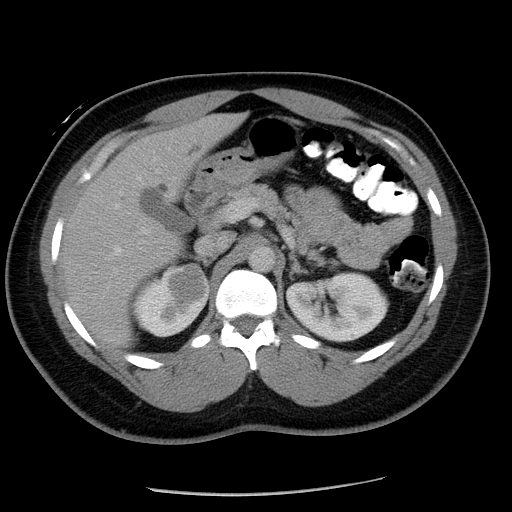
Picture 1: Axial slice of a venous-phase CT, soft-tissue window (W 360, L 60).
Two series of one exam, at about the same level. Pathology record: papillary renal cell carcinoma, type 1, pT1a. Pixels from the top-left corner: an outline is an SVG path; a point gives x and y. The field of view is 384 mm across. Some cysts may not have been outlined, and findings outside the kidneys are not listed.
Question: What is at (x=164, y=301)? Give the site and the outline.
Answer: Right kidney, averaging 130 HU; outline M183 265L170 275L167 281L171 293L177 300L194 301L201 297L207 278L206 303L184 330L162 337L138 326L133 311L136 296L149 280L160 276L168 267Z.
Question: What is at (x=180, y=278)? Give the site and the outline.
Answer: Mass in the upper pole of the right kidney, 3.1 × 2.8 cm, averaging 65 HU; outline M186 264H197L205 276L204 293L201 297L193 300H181L174 298L168 285L170 275Z.
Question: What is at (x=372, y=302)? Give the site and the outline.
Answer: Left kidney, 7.8 × 5.2 cm; outline M340 273H358L378 285L388 304L383 319L371 331L353 340L334 341L310 331L296 319L286 300L288 286Z.
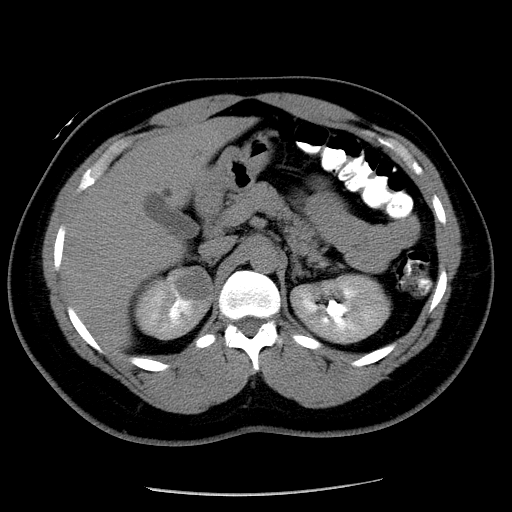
Picture 2: Delayed-phase CT, axial slice, soft-tissue window (W 300, L 70).
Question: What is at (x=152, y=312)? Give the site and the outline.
Answer: Right kidney; outline M183 266L173 281L180 298L200 302L207 298L212 291L211 304L203 318L192 330L179 337L158 339L142 333L134 321V305L144 285L174 268Z.
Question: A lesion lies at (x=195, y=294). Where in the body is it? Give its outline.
Answer: Mass in the upper pole of the right kidney, 3.0 × 2.8 cm, mean 55 HU; outline M199 266L206 270L212 284L211 293L207 298L200 301H189L180 298L175 289L174 281L180 270L184 267Z.
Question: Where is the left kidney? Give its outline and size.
Answer: Outline M344 273L367 275L376 279L391 304L390 314L376 332L359 341L346 344L331 342L311 332L295 314L289 298L294 286L335 278Z, 7.8 × 5.4 cm.
The mass in the upper pole of the right kidney measures 65 HU on picture 1 (venous phase) and 55 HU on picture 2 (delayed phase).